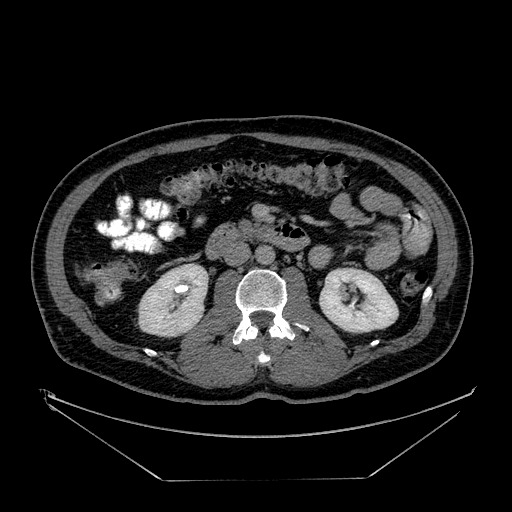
Picture 1: Axial slice of a contrast-enhanced CT, soft-tissue window (W 400, L 90).
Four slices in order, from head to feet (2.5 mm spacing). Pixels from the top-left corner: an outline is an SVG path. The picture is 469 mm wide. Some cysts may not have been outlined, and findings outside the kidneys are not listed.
[{"finding": "right kidney", "details": "82 mm in long axis, averaging 170 HU", "outline": "M194 263L204 267L208 283L204 311L198 323L178 336H157L142 332L138 326V305L147 288L161 275L179 265Z"}, {"finding": "left kidney", "details": "77 × 58 mm", "outline": "M351 267L363 269L377 277L397 306L398 315L395 323L382 329L362 333L346 332L324 315L319 304V294L327 273L333 269Z"}]
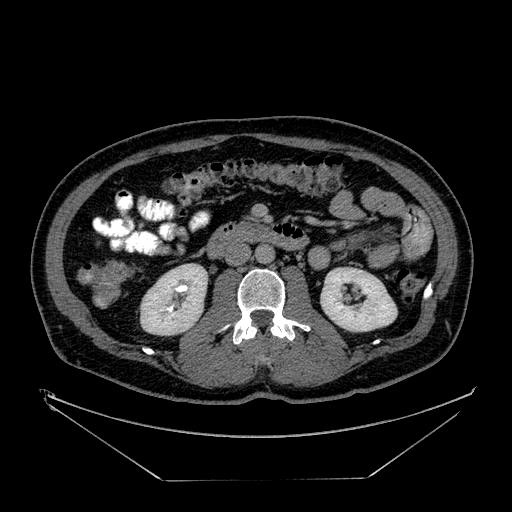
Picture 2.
[{"finding": "right kidney", "details": "80 mm in long axis, averaging 170 HU", "outline": "M194 263L202 265L208 279L203 311L196 323L186 331L173 336H161L143 331L139 322V307L147 289L162 274L179 265Z"}, {"finding": "left kidney", "details": "76 × 58 mm", "outline": "M348 266L363 269L377 277L395 303L397 314L394 321L385 327L367 332H350L339 327L324 313L319 301L324 278L328 272L337 267Z"}]
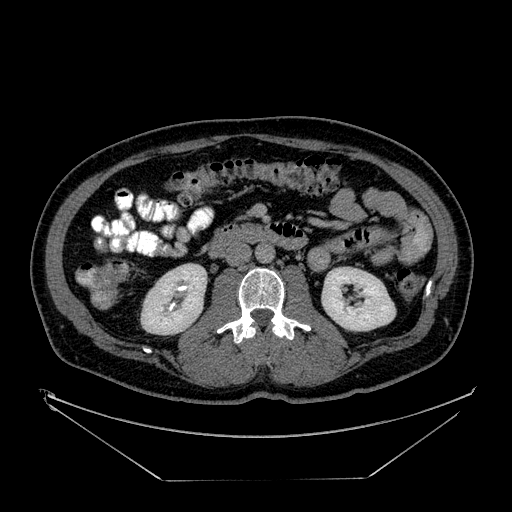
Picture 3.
[{"finding": "right kidney", "details": "80 × 51 mm, about 170 HU", "outline": "M193 263L201 265L207 274L203 309L196 321L183 332L172 335H158L143 330L140 323L143 299L156 280L179 265Z"}, {"finding": "left kidney", "details": "75 × 56 mm", "outline": "M340 266H350L381 279L395 305V318L384 326L364 332H352L336 324L321 303L324 279L328 271Z"}]
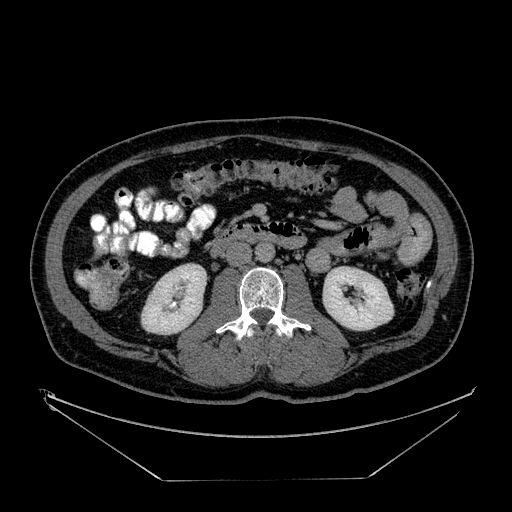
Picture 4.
[{"finding": "right kidney", "details": "79 mm in long axis, averaging 170 HU", "outline": "M193 263L201 265L205 269L206 282L202 308L196 318L182 331L169 335L146 332L142 327L140 316L147 296L157 281L179 265Z"}, {"finding": "left kidney", "details": "73 × 55 mm", "outline": "M342 265L352 266L380 279L394 308L392 318L365 331H355L338 323L327 313L322 299L324 279L328 271Z"}]